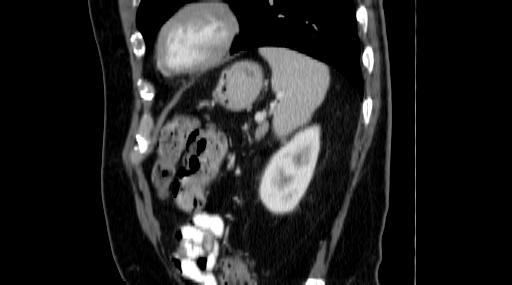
TECHNIQUE: Sagittal reformat of a contrast-enhanced CT, soft-tissue window.
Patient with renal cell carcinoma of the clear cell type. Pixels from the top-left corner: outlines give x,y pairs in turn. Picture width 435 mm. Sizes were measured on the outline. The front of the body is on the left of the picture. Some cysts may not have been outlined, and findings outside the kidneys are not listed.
FINDINGS: The left kidney is seen (83 × 39 mm); outline (309,126,317,126,319,128,319,151,307,187,293,210,288,213,273,213,260,197,260,183,268,162,297,132).